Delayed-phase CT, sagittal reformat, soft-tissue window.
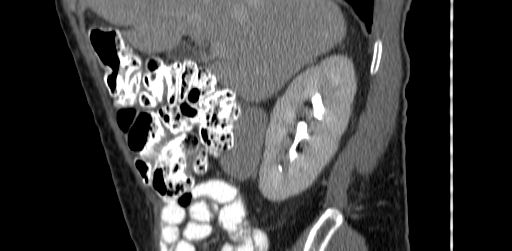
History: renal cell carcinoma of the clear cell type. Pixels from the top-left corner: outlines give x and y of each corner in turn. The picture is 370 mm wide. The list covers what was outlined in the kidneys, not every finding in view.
FINDINGS: The right kidney is seen (120 × 55 mm); <outline>331 54 345 54 353 64 356 90 348 124 337 150 304 191 280 202 272 202 258 188 258 176 271 111 276 100 304 69</outline>.